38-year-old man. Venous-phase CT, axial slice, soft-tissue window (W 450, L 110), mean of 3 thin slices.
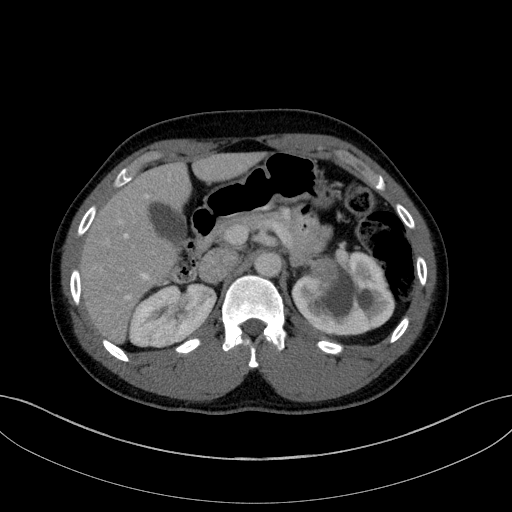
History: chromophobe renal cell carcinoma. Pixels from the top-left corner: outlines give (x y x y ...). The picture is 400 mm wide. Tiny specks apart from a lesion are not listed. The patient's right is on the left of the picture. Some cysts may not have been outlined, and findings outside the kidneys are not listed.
FINDINGS:
1. The picture shows the right kidney, 76 × 43 mm, about 170 HU; outline (191 284 202 284 215 292 216 299 204 322 179 342 164 347 142 347 131 342 130 330 137 306 157 291 175 286 183 293).
2. Outer part of the tumor in the left kidney: 29 × 26 mm; outline (323 257 330 257 334 258 336 259 342 270 346 274 346 276 345 278 342 277 339 279 338 282 333 286 325 290 324 288 321 286 319 281 311 274 311 265 312 263 316 259).
3. Left kidney: mean 150 HU; outline (352 252 362 252 371 256 383 271 395 304 391 316 384 323 360 334 337 335 318 329 301 315 292 296 293 286 301 276 310 273 325 290 330 288 320 301 326 307 341 313 348 308 352 295 346 274 338 262).
4. Cyst in the upper pole of the left kidney: 14 mm in long axis, about 15 HU; outline (365 289 369 290 372 295 372 302 369 306 361 305 358 299 359 293).